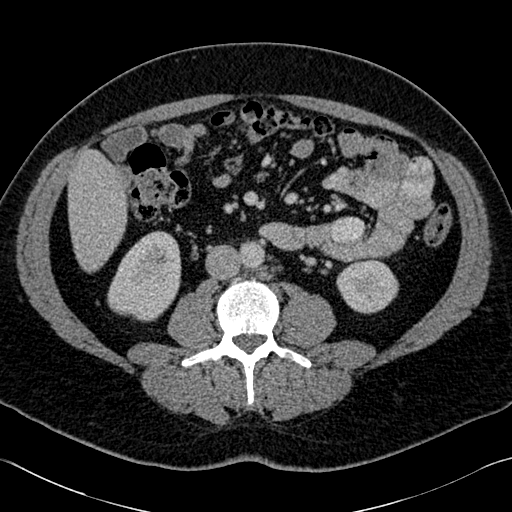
Picture 1: Contrast-enhanced CT, axial slice, soft-tissue window (W 350, L 50).
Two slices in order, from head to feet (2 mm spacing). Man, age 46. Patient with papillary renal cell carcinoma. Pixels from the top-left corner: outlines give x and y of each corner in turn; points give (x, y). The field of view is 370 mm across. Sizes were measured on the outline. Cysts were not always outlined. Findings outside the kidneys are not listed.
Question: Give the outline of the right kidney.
Answer: <outline>163 231 175 241 180 254 180 283 172 301 157 319 150 321 141 321 130 314 111 310 107 300 108 293 122 258 145 235</outline>, 6.9 × 4.7 cm, averaging 100 HU.
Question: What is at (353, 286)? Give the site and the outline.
Answer: Left kidney, 4.7 × 3.9 cm, averaging 100 HU; <outline>377 260 388 267 398 281 398 292 382 309 367 313 354 310 342 298 336 279 341 271 354 263</outline>.
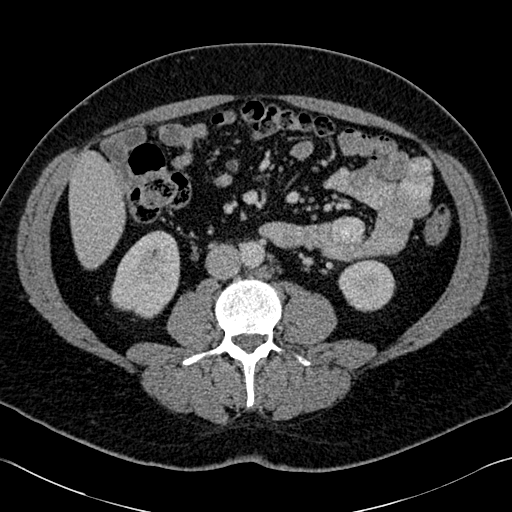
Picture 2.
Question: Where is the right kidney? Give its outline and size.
Answer: <outline>164 231 174 239 179 253 179 278 171 299 150 318 114 306 111 291 121 259 148 233</outline>, 6.6 × 4.6 cm, mean 100 HU.
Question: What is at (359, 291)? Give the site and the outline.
Answer: Left kidney, 4.1 cm in long axis, about 100 HU; <outline>362 260 376 260 390 271 394 282 393 292 388 302 372 310 357 309 351 305 338 283 341 272</outline>.